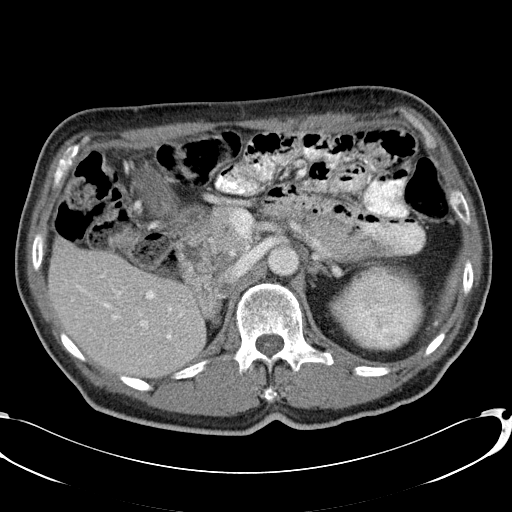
Axial slice of a venous-phase CT, soft-tissue window (W 350, L 50).
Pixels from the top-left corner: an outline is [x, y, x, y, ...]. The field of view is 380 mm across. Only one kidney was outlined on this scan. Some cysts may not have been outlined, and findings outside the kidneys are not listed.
- Left kidney: 7.0 × 6.2 cm, about 115 HU; outline [371, 267, 381, 267, 391, 275, 410, 278, 422, 309, 421, 319, 409, 340, 390, 350, 372, 350, 358, 345, 334, 319, 329, 309, 332, 298, 355, 275]